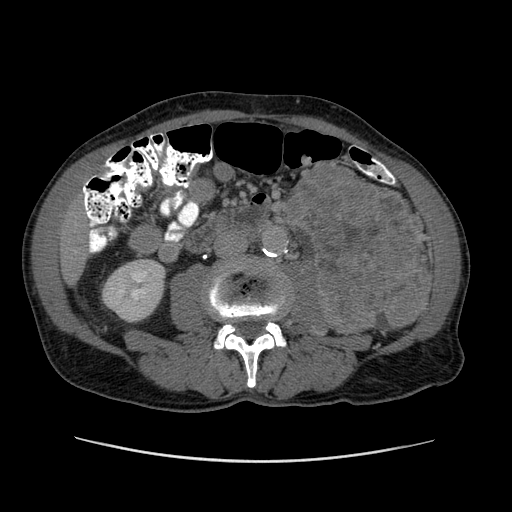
Delayed-phase CT, axial slice, soft-tissue window (W 450, L 110).
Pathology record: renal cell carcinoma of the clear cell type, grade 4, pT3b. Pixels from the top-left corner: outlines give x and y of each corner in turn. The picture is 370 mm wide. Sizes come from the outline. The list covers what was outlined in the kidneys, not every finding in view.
- Right kidney: 5.1 × 4.2 cm, mean 155 HU; <outline>153 259 165 272 164 289 159 303 152 314 140 321 128 322 120 319 102 300 103 287 108 277 132 260</outline>
- Left renal mass: 13.6 × 9.3 cm, averaging 70 HU; <outline>332 161 348 167 369 182 400 192 408 201 412 212 422 221 422 244 431 267 432 280 426 307 410 325 398 330 373 328 346 334 336 333 326 322 319 304 312 259 304 254 297 229 287 222 283 211 284 202 298 182 301 172 315 163</outline>